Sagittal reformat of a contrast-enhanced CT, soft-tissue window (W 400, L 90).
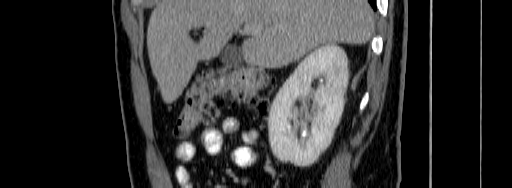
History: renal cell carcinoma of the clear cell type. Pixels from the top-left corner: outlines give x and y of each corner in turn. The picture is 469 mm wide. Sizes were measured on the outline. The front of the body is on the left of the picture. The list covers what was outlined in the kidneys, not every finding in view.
The picture shows the right kidney, 12.1 cm in long axis; <outline>323 44 338 44 344 49 349 60 349 77 343 111 332 140 312 165 294 165 290 162 281 162 274 157 269 145 267 118 272 101 285 79 306 55</outline>.